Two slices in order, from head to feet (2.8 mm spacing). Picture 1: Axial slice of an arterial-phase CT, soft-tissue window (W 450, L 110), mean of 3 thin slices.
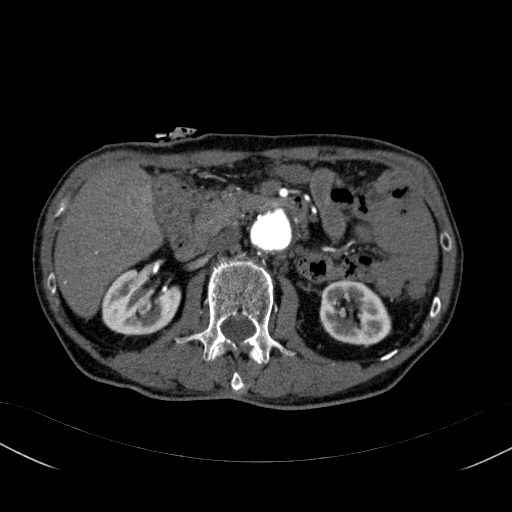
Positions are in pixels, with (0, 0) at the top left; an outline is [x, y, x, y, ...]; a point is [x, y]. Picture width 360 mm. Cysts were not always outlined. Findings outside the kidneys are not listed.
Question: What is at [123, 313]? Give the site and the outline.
Answer: Right kidney, 5.9 × 4.7 cm; outline [130, 270, 141, 271, 149, 276, 149, 282, 144, 285, 146, 288, 158, 280, 159, 283, 150, 298, 143, 293, 137, 302, 138, 308, 144, 314, 151, 307, 150, 300, 155, 298, 165, 283, 178, 286, 180, 300, 171, 321, 159, 330, 147, 334, 128, 335, 110, 329, 102, 319, 101, 309, 104, 295, 118, 275].
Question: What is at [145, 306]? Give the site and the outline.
Answer: Outer part of the region outlined for the mass in the right kidney; outline [145, 294, 148, 295, 150, 306, 149, 310, 144, 313, 138, 308, 138, 303, 141, 296].
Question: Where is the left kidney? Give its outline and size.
Answer: Outline [339, 280, 351, 280, 362, 283, 378, 294, 390, 320, 387, 335, 366, 346, 344, 342, 328, 334, 319, 313, 321, 295, 325, 286], 5.6 × 4.3 cm.
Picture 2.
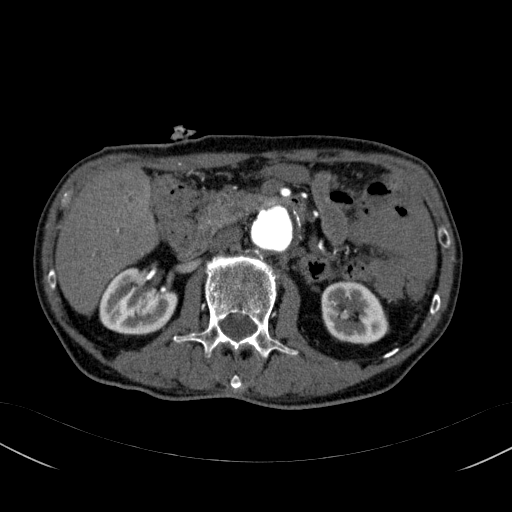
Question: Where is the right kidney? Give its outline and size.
Answer: Outline [137, 268, 157, 277, 159, 280, 157, 288, 167, 285, 176, 294, 177, 301, 172, 315, 153, 332, 120, 333, 109, 329, 100, 320, 99, 304, 103, 292, 116, 274, 126, 269], 5.7 × 4.8 cm.
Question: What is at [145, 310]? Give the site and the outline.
Answer: Region outlined for the mass in the right kidney; outline [143, 290, 150, 290, 155, 291, 158, 295, 157, 308, 153, 313, 140, 315, 136, 313, 134, 308, 136, 296].
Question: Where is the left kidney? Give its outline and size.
Answer: Outline [339, 282, 356, 283, 366, 287, 378, 298, 387, 322, 385, 335, 378, 340, 367, 343, 344, 341, 333, 336, 327, 331, 322, 317, 321, 297, 325, 287], 5.4 × 4.2 cm.
Tissue diagnosis of the mass in the right kidney: chromophobe RCC.